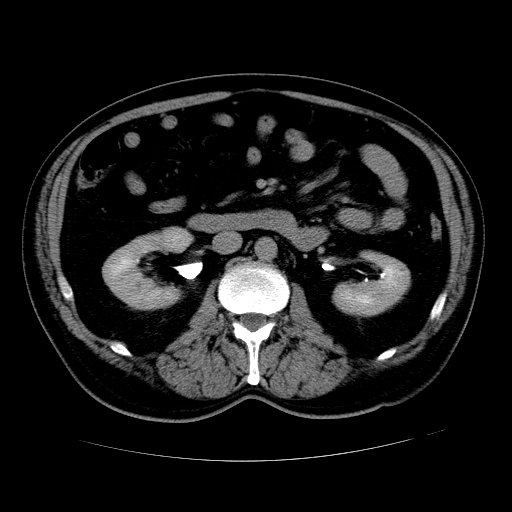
Contrast-enhanced CT (delayed phase), axial slice, soft-tissue window (W 300, L 70).
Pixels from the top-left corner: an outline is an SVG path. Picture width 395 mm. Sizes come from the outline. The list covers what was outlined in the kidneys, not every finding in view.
The right kidney (part 1 of 2) is seen (averaging 100 HU); outline M176 226L189 229L193 237L192 244L180 253L166 255L153 252L155 257L150 261L152 269L145 273L150 277L155 273L162 282H172L176 287L181 286L182 297L170 306L153 310L132 309L105 285L101 271L103 263L113 251L134 237L163 227Z. The picture shows the right kidney (part 2 of 2), outline M188 262L186 267L188 279L178 274L173 268V265Z. The left kidney is seen (65 × 50 mm); outline M360 252H379L405 263L410 273V286L391 308L373 316L357 317L342 312L332 302V293L336 283L350 279L358 282L363 280L365 275L356 269L366 272L370 280L379 277V270L367 262L351 261Z.